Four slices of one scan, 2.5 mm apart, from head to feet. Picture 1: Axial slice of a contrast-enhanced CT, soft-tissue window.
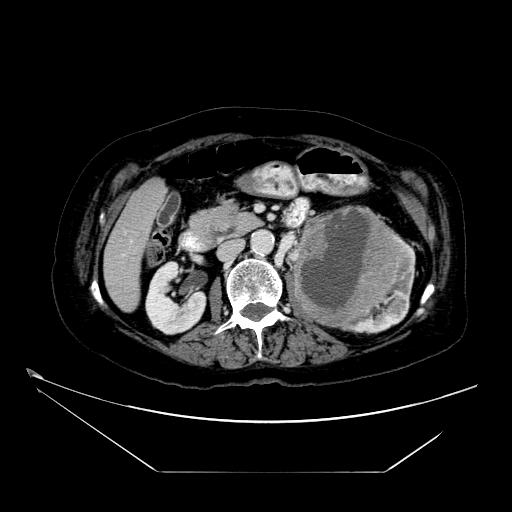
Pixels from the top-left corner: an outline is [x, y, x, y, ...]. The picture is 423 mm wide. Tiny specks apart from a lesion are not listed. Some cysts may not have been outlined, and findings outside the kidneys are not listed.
Right kidney: 61 × 50 mm; outline [169, 261, 175, 261, 178, 263, 180, 273, 177, 280, 171, 282, 174, 292, 170, 291, 167, 295, 175, 302, 181, 303, 186, 295, 179, 293, 179, 290, 183, 281, 188, 280, 198, 290, 203, 292, 205, 297, 205, 306, 200, 319, 189, 329, 172, 334, 164, 333, 154, 328, 145, 309, 145, 300, 153, 275]. Region outlined for the tumor in the left kidney: outline [343, 206, 363, 206, 378, 214, 407, 243, 411, 259, 408, 268, 400, 275, 386, 300, 350, 329, 327, 326, 304, 318, 294, 295, 291, 253, 301, 239, 306, 222, 323, 212]. The picture shows the left kidney, outline [409, 248, 411, 248, 415, 256, 414, 276, 405, 318, 388, 329, 374, 333, 350, 330, 386, 300, 410, 264].
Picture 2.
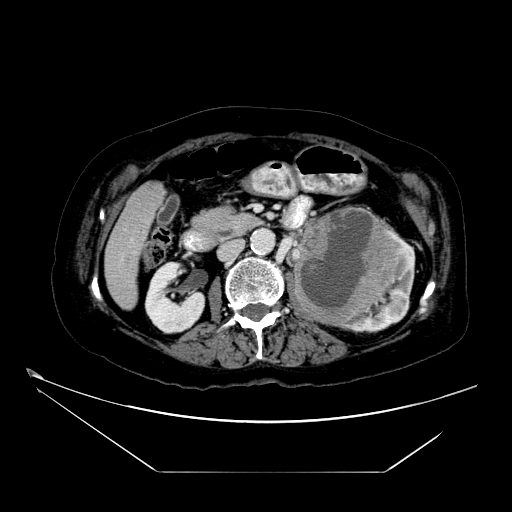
Right kidney: 60 × 50 mm; outline [174, 261, 182, 264, 182, 271, 170, 287, 175, 288, 188, 279, 203, 294, 204, 305, 199, 318, 190, 328, 168, 333, 153, 324, 144, 304, 154, 273, 165, 263]. The picture shows the region outlined for the tumor in the left kidney, outline [349, 205, 365, 208, 387, 222, 400, 238, 404, 259, 396, 280, 382, 300, 344, 328, 310, 319, 300, 310, 294, 293, 291, 255, 309, 220]. The left kidney is seen; outline [401, 239, 408, 243, 413, 249, 415, 261, 406, 315, 386, 329, 377, 331, 346, 329, 350, 322, 382, 300, 403, 268, 405, 255].
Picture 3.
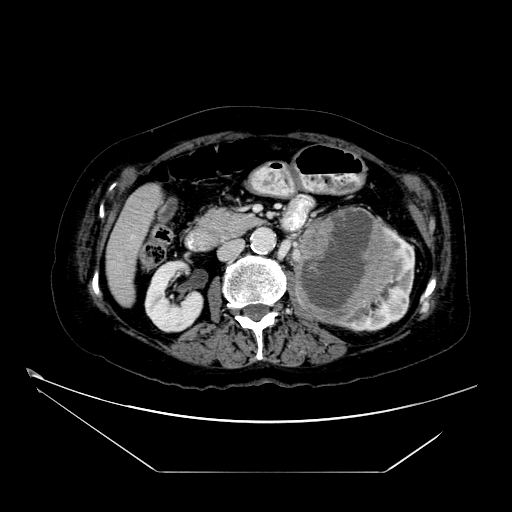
The right kidney is seen (60 × 48 mm); outline [169, 261, 185, 262, 190, 271, 188, 276, 181, 273, 173, 280, 167, 290, 168, 295, 179, 302, 183, 296, 174, 288, 189, 280, 202, 299, 198, 317, 190, 326, 177, 331, 165, 331, 158, 328, 147, 316, 144, 306, 146, 292, 153, 274]. The picture shows the region outlined for the tumor in the left kidney, outline [354, 206, 379, 217, 396, 232, 399, 264, 393, 281, 379, 300, 342, 325, 314, 319, 301, 308, 295, 294, 296, 279, 291, 256, 311, 220, 342, 207]. Left kidney: outline [397, 233, 413, 247, 415, 258, 408, 309, 400, 319, 381, 329, 354, 330, 342, 326, 360, 311, 379, 300, 393, 282, 400, 264].
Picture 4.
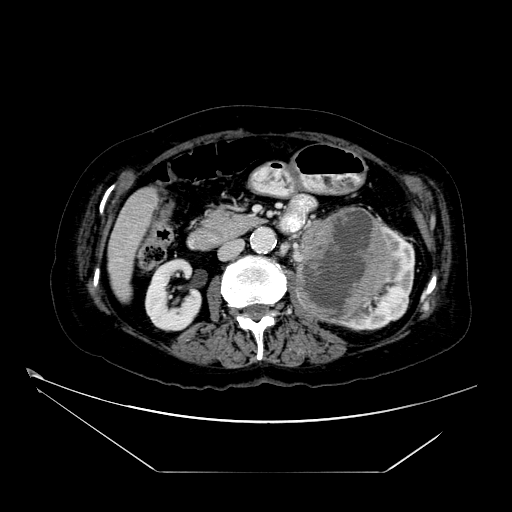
Right kidney: 61 mm in long axis; outline [182, 259, 191, 266, 191, 277, 186, 279, 180, 274, 173, 277, 168, 288, 172, 298, 168, 303, 178, 300, 176, 305, 179, 305, 188, 291, 175, 287, 191, 282, 201, 295, 201, 305, 185, 328, 161, 329, 153, 325, 145, 310, 146, 292, 154, 272, 168, 261]. The region outlined for the tumor in the left kidney is seen; outline [354, 206, 367, 210, 388, 226, 398, 245, 398, 265, 393, 278, 377, 298, 339, 324, 315, 318, 301, 308, 295, 291, 296, 263, 293, 256, 299, 246, 302, 233, 311, 222, 325, 218, 341, 208]. The left kidney is seen; outline [389, 228, 410, 242, 414, 251, 414, 272, 408, 307, 399, 319, 379, 329, 350, 329, 340, 324, 377, 298, 398, 269, 399, 246].
Tissue diagnosis of the tumor in the left kidney: clear cell RCC.